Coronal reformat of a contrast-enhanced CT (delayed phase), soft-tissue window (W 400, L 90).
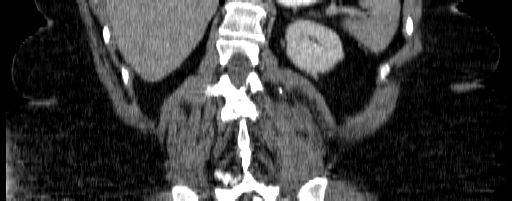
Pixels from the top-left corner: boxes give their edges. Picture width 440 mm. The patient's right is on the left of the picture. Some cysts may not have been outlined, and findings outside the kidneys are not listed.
FINDINGS: The picture shows the left kidney, 5.6 cm in long axis, about 150 HU; box (left=285, top=17, right=344, bottom=75).